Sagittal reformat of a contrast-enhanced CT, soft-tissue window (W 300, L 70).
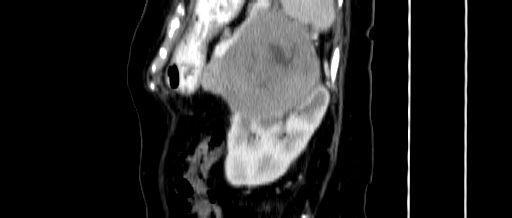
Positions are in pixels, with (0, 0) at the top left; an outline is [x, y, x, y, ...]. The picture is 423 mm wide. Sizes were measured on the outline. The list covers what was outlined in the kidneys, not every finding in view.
[{"finding": "region outlined for the tumor in the left kidney", "outline": "[279, 12, 306, 28, 319, 58, 321, 86, 306, 105, 287, 112, 266, 128, 244, 126, 231, 119, 232, 112, 222, 95, 243, 94, 264, 80, 270, 70, 265, 59, 266, 52, 251, 41, 242, 41, 242, 38, 261, 15]"}, {"finding": "left kidney", "outline": "[320, 88, 329, 90, 329, 102, 319, 126, 287, 172, 268, 184, 255, 187, 236, 187, 229, 183, 224, 174, 224, 161, 227, 152, 226, 134, 231, 121, 244, 127, 266, 129, 288, 112, 306, 105]"}]